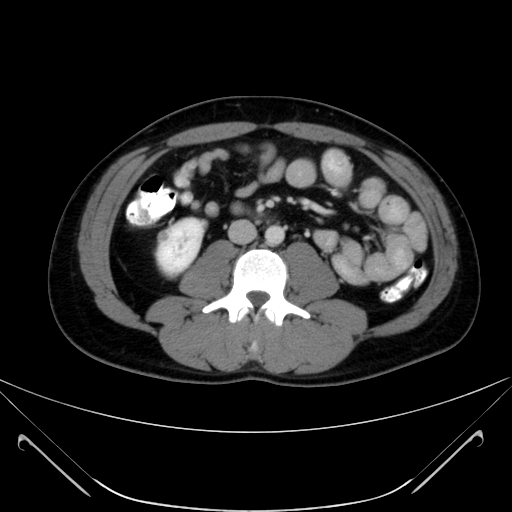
Picture 1: Axial slice of a contrast-enhanced CT (venous phase), soft-tissue window (W 360, L 60).
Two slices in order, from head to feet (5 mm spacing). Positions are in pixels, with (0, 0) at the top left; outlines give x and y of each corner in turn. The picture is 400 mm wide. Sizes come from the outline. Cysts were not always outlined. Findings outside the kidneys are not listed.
The right kidney is seen (5.5 cm in long axis, about 175 HU); <outline>183 217 204 219 206 226 201 247 193 263 175 278 162 275 157 269 154 254 158 232</outline>.
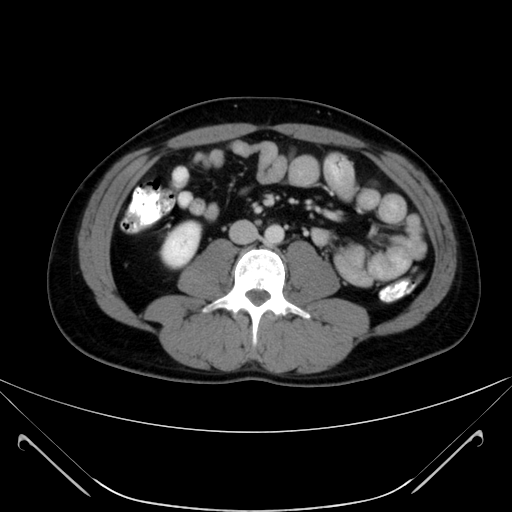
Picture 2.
The picture shows the right kidney, 4.3 × 2.8 cm; <outline>186 220 193 220 198 222 202 227 198 248 193 257 180 269 170 269 165 266 160 259 158 252 167 232</outline>.